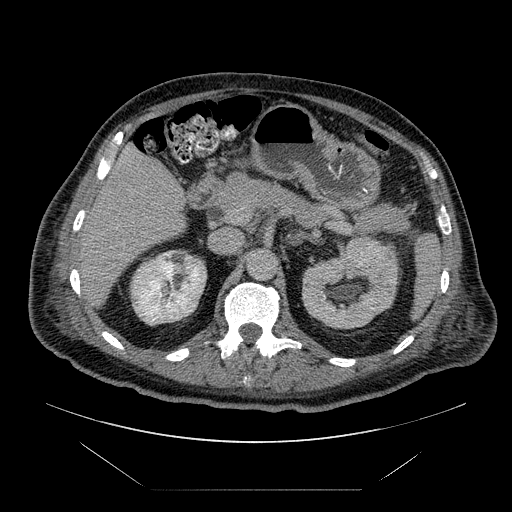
Picture 1: Axial slice of a contrast-enhanced CT, soft-tissue window (W 360, L 60).
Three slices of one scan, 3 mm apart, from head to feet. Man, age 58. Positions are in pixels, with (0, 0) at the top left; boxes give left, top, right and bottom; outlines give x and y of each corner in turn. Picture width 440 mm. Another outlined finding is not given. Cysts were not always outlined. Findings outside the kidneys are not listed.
- Right kidney: 75 mm in long axis; <outline>170 250 186 251 201 258 206 267 207 278 195 311 180 320 156 325 148 325 136 316 131 305 128 290 131 277 142 261</outline>
- Right renal cyst: 13 × 10 mm; <outline>174 253 180 253 184 255 182 263 174 263 170 260 171 255</outline>
- Left kidney: 94 × 68 mm; <outline>367 236 392 244 399 267 397 288 393 304 365 325 348 329 324 325 306 311 301 293 303 274 308 267 320 261 339 256 353 237</outline>
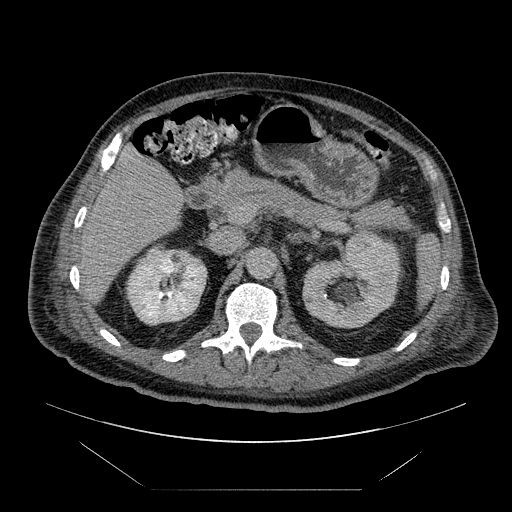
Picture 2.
- Right kidney: 75 × 66 mm; <outline>155 244 163 244 166 248 185 250 200 258 206 267 207 277 199 304 193 314 178 321 148 325 135 316 126 297 125 287 136 259</outline>
- Right renal cyst: 9 × 8 mm; <box>171 254 180 263</box>
- Left kidney: 96 × 68 mm; <outline>361 231 373 232 392 240 399 252 401 269 397 284 398 289 392 305 366 324 351 328 327 325 307 311 302 297 303 280 306 271 313 264 339 258 349 237</outline>
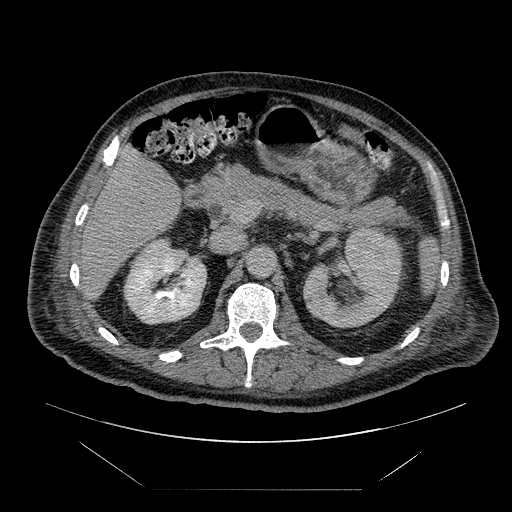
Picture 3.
- Right kidney: 78 mm in long axis; <outline>167 237 172 247 201 258 207 270 207 283 200 305 191 315 180 320 151 325 141 322 129 309 123 296 123 286 130 264 142 247 155 239</outline>
- Left kidney: 100 mm in long axis; <outline>365 227 386 230 397 237 402 256 399 287 393 303 378 316 358 326 340 328 312 316 303 297 303 286 308 271 318 264 332 264 341 257 347 237 354 230</outline>